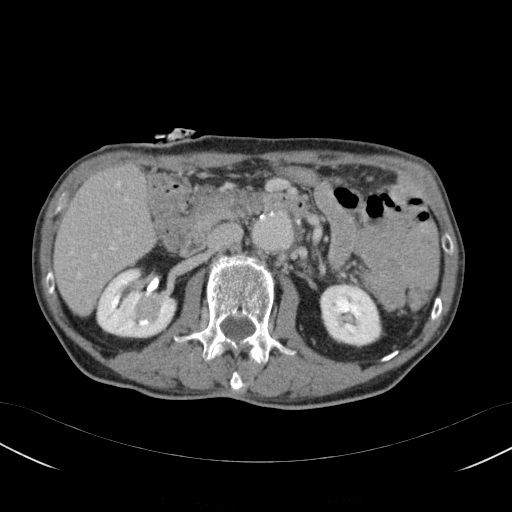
TECHNIQUE: Contrast-enhanced CT, axial slice, soft-tissue window (W 400, L 50).
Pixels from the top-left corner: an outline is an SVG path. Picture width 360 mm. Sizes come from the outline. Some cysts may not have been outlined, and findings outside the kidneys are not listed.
FINDINGS:
1. The right kidney is seen (58 × 50 mm); outline M132 268H141L145 273L158 278V290L166 287L171 291L176 302L174 314L169 323L158 333L147 337H124L106 332L98 325L96 318L98 302L103 289L118 273Z.
2. The picture shows the region outlined for the tumor in the middle part of the right kidney, outline M144 293L152 294L156 295L160 305L157 316L155 318L147 320L136 319L133 316V308L135 302L138 299L139 295Z.
3. The left kidney is seen (52 mm in long axis); outline M345 284L366 291L378 309L382 328L380 338L367 345L355 346L337 341L328 334L321 317L320 298L326 288Z.
IMPRESSION: Pathology of the tumor in the middle part of the right kidney: chromophobe renal cell carcinoma.